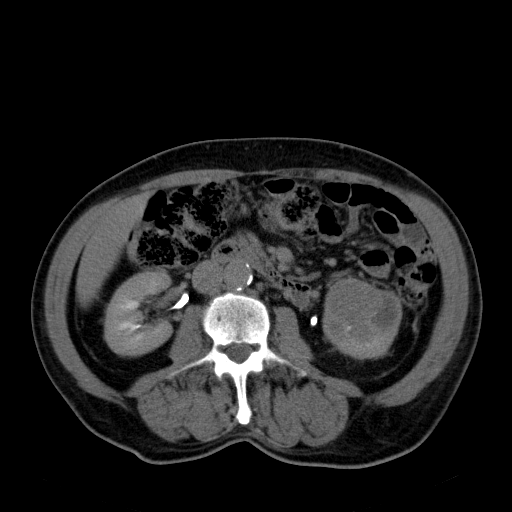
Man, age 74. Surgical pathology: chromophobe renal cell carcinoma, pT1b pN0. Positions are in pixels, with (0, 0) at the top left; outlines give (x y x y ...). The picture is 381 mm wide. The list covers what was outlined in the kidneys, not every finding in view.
[{"finding": "right kidney", "details": "72 × 53 mm", "outline": "(145 270 166 271 171 279 173 296 171 308 167 312 171 315 171 335 162 345 142 355 118 355 111 351 104 338 103 323 107 304 116 288 134 274)"}, {"finding": "left kidney", "details": "mean 75 HU", "outline": "(323 328 332 340 361 346 397 332 387 355 376 359 358 360 335 350 325 340)"}, {"finding": "left renal mass", "details": "62 × 54 mm, averaging 55 HU", "outline": "(351 276 380 289 394 291 400 299 402 313 397 331 366 345 347 341 338 342 329 338 324 330 323 316 325 298 330 286 338 279)"}]
Axial slice of a contrast-enhanced CT (delayed phase), soft-tissue window (W 400, L 90).